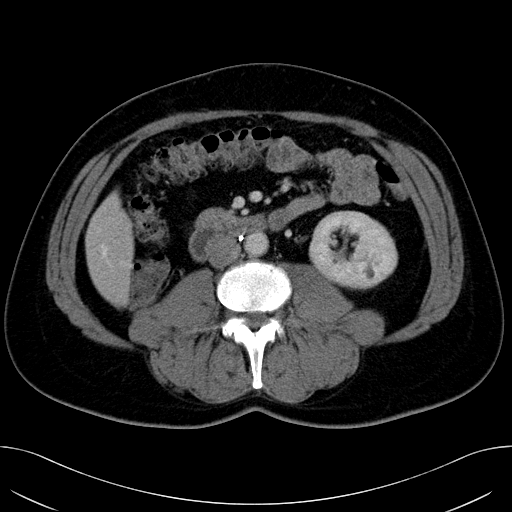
Picture 1: Axial slice of a venous-phase CT, soft-tissue window.
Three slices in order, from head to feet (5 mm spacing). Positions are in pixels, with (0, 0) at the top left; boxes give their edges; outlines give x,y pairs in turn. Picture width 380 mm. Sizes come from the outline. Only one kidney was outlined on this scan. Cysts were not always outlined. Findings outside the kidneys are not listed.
The left kidney is seen (6.8 × 5.7 cm); outline (341,210,354,210,367,214,383,224,393,238,397,253,397,263,392,274,376,285,364,289,340,286,322,276,311,263,308,252,314,228,327,214). The picture shows a left renal mass, 1.0 × 0.8 cm; box (left=364, top=266, right=374, bottom=278).
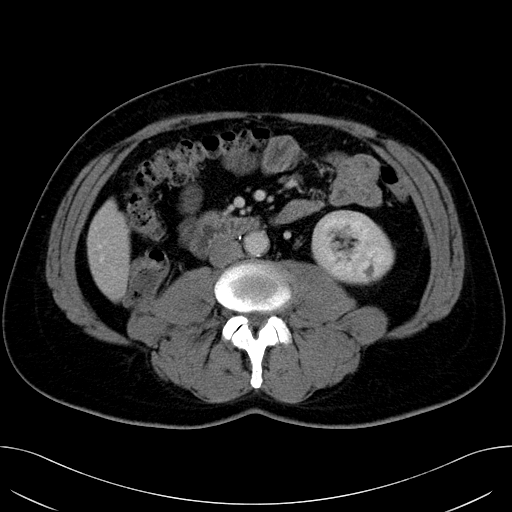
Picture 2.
Left kidney: 6.5 × 5.4 cm; outline (335,210,358,211,368,215,381,226,394,251,391,268,379,280,363,285,344,283,328,275,316,265,311,252,312,232,319,219). The picture shows a left renal mass, 0.9 × 0.7 cm; box (left=364, top=265, right=373, bottom=277).
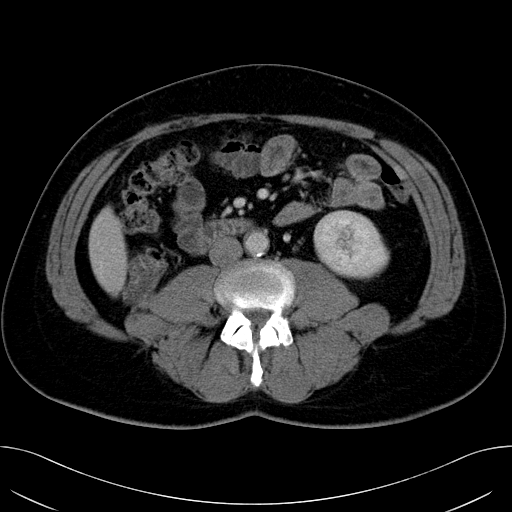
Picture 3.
The left kidney is seen (6.2 × 4.9 cm); outline (335,210,349,210,369,218,381,234,389,251,389,260,386,267,380,273,366,279,348,278,335,275,320,262,316,255,313,233,317,222,326,213).